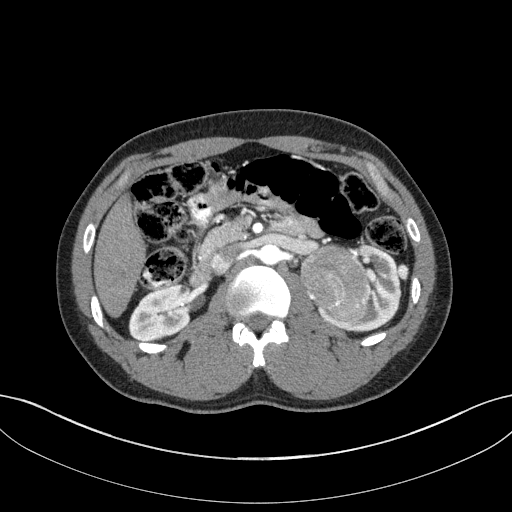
TECHNIQUE: Arterial-phase CT, axial slice, soft-tissue window (W 400, L 40).
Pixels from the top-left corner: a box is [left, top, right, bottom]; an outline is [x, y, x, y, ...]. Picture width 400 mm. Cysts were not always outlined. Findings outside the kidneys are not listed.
FINDINGS:
1. The picture shows the right kidney, 5.8 × 3.8 cm, about 150 HU; outline [181, 285, 182, 293, 189, 288, 192, 298, 186, 325, 178, 331, 155, 340, 133, 338, 129, 325, 140, 300, 149, 293, 167, 287].
2. Right renal cyst: 0.7 × 0.6 cm; box [181, 285, 186, 292].
3. A left renal mass is seen (6.5 cm in long axis, about 90 HU); outline [333, 244, 348, 249, 366, 273, 366, 311, 355, 322, 340, 320, 317, 305, 302, 281, 301, 261, 322, 246].
4. The left kidney is seen; outline [363, 245, 369, 245, 386, 252, 395, 261, 400, 288, 398, 305, 393, 318, 376, 328, 365, 331, 347, 330, 326, 321, 320, 314, 318, 306, 325, 309, 334, 317, 347, 323, 355, 322, 364, 316, 367, 310, 368, 276, 361, 263, 349, 250].
IMPRESSION: Pathology of the left renal mass: chromophobe renal cell carcinoma.